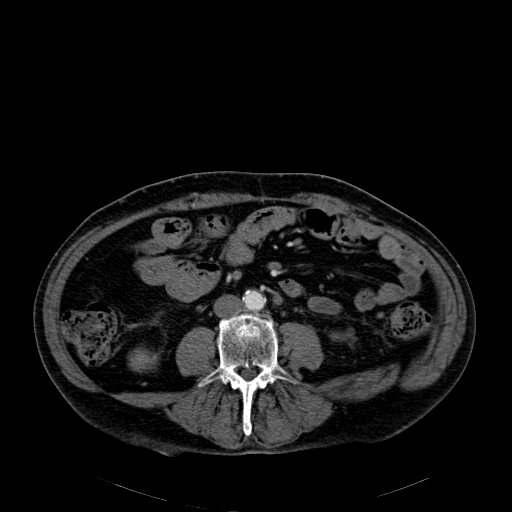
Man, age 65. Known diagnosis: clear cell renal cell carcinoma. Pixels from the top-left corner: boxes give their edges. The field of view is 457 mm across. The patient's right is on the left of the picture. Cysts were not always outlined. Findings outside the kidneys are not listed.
- Edge of the mass in the right kidney: 3.0 × 2.1 cm; box (left=128, top=347, right=159, bottom=371)
- Left kidney: 1.3 × 0.6 cm; box (left=330, top=333, right=344, bottom=339)
Axial slice of an arterial-phase CT, soft-tissue window (W 400, L 90).